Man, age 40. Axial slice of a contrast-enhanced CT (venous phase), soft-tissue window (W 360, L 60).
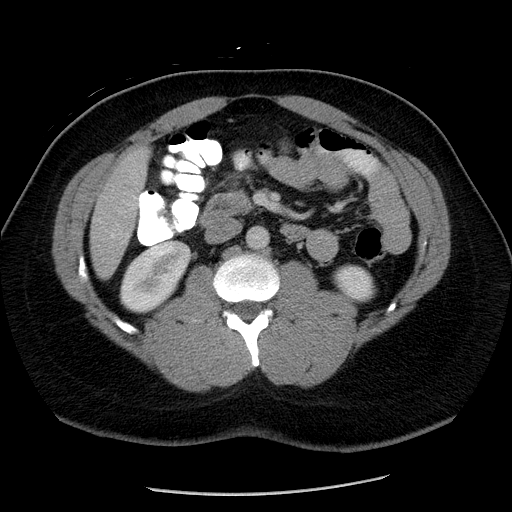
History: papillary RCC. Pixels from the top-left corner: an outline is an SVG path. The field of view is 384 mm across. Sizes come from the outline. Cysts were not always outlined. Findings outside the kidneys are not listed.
The picture shows the right kidney, 66 × 39 mm, about 130 HU; outline M171 240L187 244L190 251L189 262L175 290L167 300L146 312L131 311L121 304L119 295L123 276L137 255L148 248Z. Left kidney: 35 × 25 mm, averaging 120 HU; outline M346 264L357 265L364 268L372 277L375 288L374 296L363 302L355 301L345 296L333 282L332 276L334 270Z.